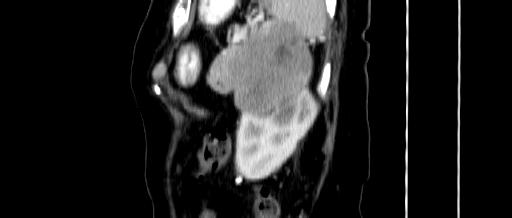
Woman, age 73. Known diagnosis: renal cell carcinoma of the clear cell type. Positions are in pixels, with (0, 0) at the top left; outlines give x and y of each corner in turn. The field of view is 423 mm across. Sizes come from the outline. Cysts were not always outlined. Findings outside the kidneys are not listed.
FINDINGS:
1. Outer part of the region outlined for the mass in the left kidney: <outline>277 24 300 37 310 52 312 65 307 92 295 102 258 117 243 114 234 104 234 97 236 94 245 94 260 87 269 80 276 67 272 62 269 46 261 40</outline>.
2. The left kidney is seen; <outline>310 92 319 103 318 114 308 133 280 169 268 177 255 181 235 171 235 134 241 115 251 115 258 118 295 103</outline>.
Sagittal reformat of a contrast-enhanced CT, soft-tissue window.